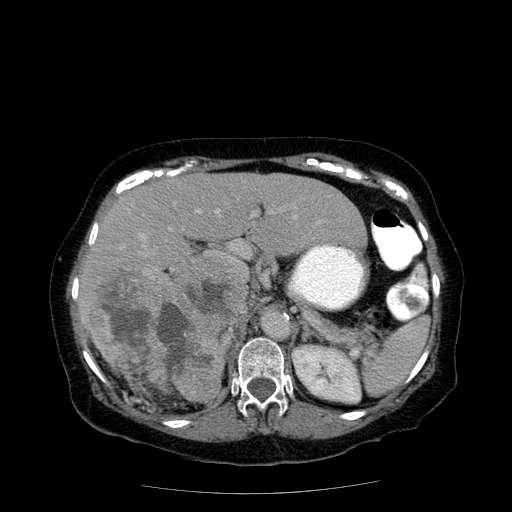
Delayed-phase CT, axial slice, soft-tissue window (W 400, L 90).
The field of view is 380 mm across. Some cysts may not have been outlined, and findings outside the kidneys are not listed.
Right renal mass: 12.1 cm in long axis, about 85 HU. The picture shows the left kidney, 6.2 cm in long axis, mean 175 HU.
Pathology of the right renal mass: clear cell renal cell carcinoma.